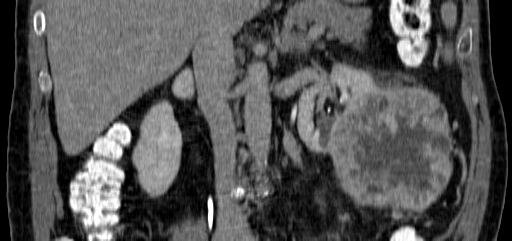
Coronal reformat of a contrast-enhanced CT (delayed phase), soft-tissue window.
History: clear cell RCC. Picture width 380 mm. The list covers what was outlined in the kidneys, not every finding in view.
The right kidney is seen (7.1 × 3.6 cm). Left kidney. Mass in the left kidney: 10.2 cm in long axis.